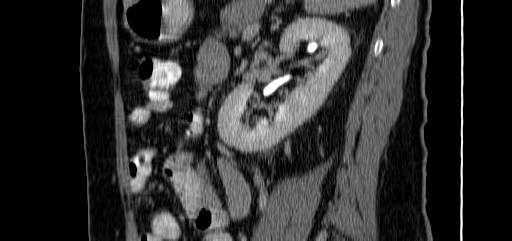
TECHNIQUE: Delayed-phase CT, sagittal reformat, soft-tissue window (W 450, L 110).
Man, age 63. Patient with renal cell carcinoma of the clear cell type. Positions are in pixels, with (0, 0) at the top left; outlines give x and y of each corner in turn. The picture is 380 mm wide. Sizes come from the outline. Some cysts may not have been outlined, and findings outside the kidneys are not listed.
FINDINGS: Left kidney: <outline>302 16 318 16 344 26 350 36 351 56 324 102 308 121 264 151 239 151 222 142 217 130 217 115 222 101 239 83 262 76 269 59 278 54 276 49 281 34 288 24</outline>.